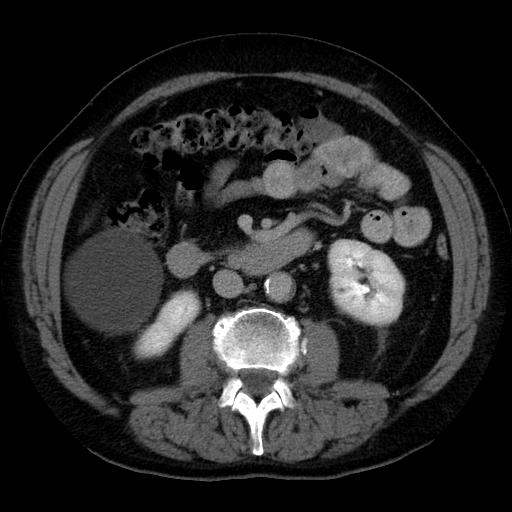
Contrast-enhanced CT (delayed phase), axial slice, soft-tissue window (W 450, L 110).
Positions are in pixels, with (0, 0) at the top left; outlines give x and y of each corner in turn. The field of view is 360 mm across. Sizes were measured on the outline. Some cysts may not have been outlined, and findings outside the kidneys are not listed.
Right kidney: <outline>183 289 194 290 201 302 201 309 172 347 158 357 135 358 132 351 133 343 142 327 153 321 161 304 173 292</outline>. The picture shows the left kidney, 7.2 × 5.3 cm; <outline>354 239 365 242 385 252 394 260 405 283 403 306 396 321 385 326 369 325 358 322 337 309 328 289 330 271 327 265 328 248 334 240</outline>.